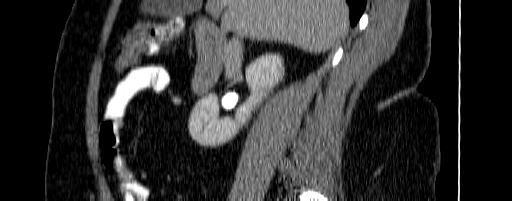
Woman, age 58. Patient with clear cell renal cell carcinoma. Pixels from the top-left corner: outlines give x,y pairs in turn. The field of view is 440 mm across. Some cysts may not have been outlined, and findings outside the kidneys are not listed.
The right kidney is seen (averaging 155 HU); outline (266,52,275,52,281,56,284,68,282,80,229,141,214,147,202,145,192,139,189,133,189,118,198,99,213,93,219,98,223,96,233,99,237,96,239,103,250,93,245,80,245,67).
Sagittal reformat of a delayed-phase CT, soft-tissue window (W 400, L 90).